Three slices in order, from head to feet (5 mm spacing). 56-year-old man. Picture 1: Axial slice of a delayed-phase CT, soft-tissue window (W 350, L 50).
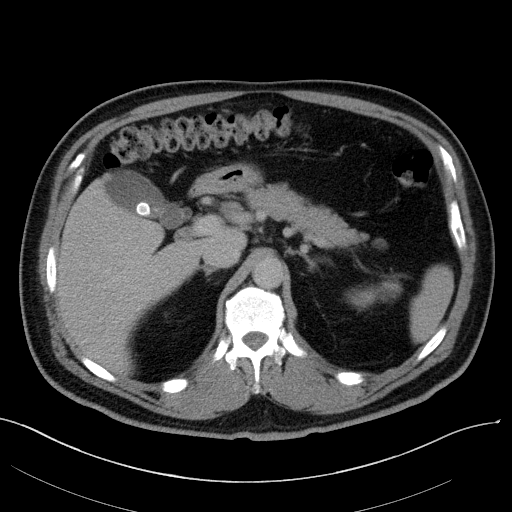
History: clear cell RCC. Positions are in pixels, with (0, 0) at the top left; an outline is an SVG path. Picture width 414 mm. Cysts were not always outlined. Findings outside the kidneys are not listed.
FINDINGS:
1. The left kidney is seen (mean 10 HU); outline M391 279L397 280L401 287V290L400 288L395 285H384L379 291L381 300L378 299L362 309L356 308L349 302L347 296L352 289L377 286L383 281Z.
2. The picture shows a left renal cyst, 18 mm in long axis, mean 0 HU; outline M384 286H395L400 288L399 295L390 300H382L380 297V291Z.
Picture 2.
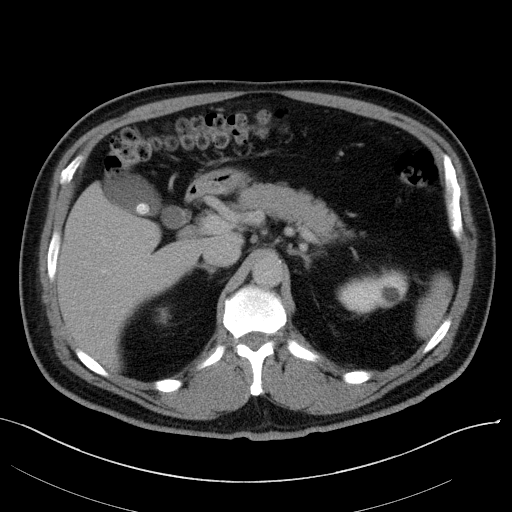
FINDINGS:
1. Right kidney: 14 × 11 mm, averaging 10 HU; outline M159 308H166L170 316L165 323L158 321Z.
2. Left kidney: averaging 85 HU; outline M384 270H398L407 279L403 299L401 300L398 288L384 285L380 289L381 297L385 303L392 305L378 307L368 313H356L348 310L337 296L338 289L350 279L379 275Z.
3. A left renal cyst is seen (18 × 15 mm, averaging 0 HU); outline M384 286H391L397 288L401 297L400 300L390 305L386 303L381 297V288Z.
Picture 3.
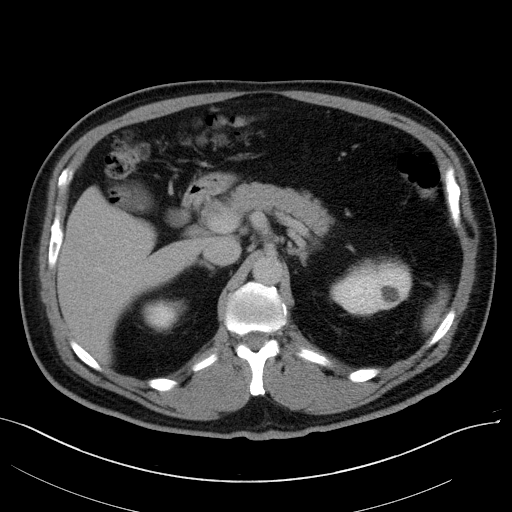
FINDINGS:
1. The picture shows the right kidney, 36 × 26 mm; outline M160 299L183 301L185 309L171 329L158 331L146 324L142 310L143 306L148 301Z.
2. Left kidney: 69 × 44 mm; outline M365 259L399 260L407 265L412 278L406 299L389 309L365 316L347 313L330 299L329 291L331 284L352 265Z.
3. The picture shows a left renal cyst, 18 × 14 mm, about 10 HU; outline M384 285H389L398 288L399 292V299L392 302H387L382 300L380 293V287Z.